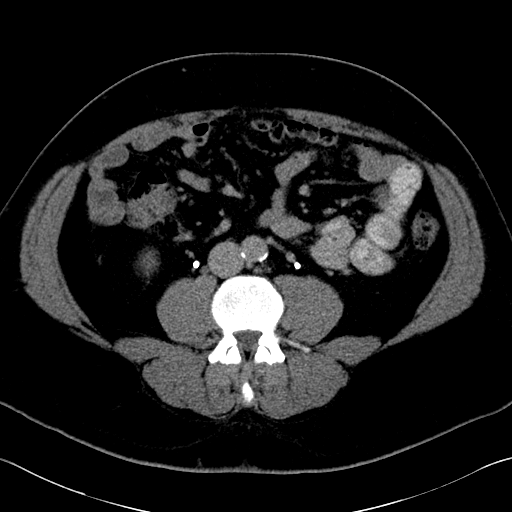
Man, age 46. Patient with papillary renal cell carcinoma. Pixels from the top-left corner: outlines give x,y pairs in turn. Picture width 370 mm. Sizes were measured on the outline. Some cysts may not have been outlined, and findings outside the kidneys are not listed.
Right kidney: 20 × 16 mm, mean 10 HU; outline (144,249,152,249,157,251,159,264,156,270,147,276,138,267,137,263,140,253).
Contrast-enhanced CT (delayed phase), axial slice, soft-tissue window (W 300, L 70).